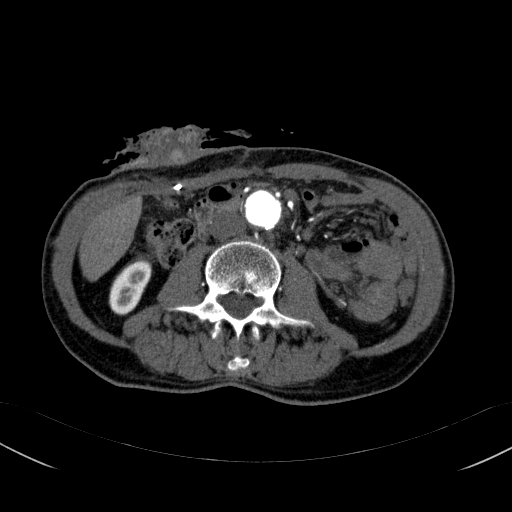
Picture 1: Arterial-phase CT, axial slice, soft-tissue window (W 450, L 110), mean of 3 thin slices.
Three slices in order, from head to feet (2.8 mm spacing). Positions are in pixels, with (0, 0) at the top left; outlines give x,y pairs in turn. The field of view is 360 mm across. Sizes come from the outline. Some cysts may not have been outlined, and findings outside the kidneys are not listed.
Right kidney: 44 mm in long axis; outline (133,261,148,261,151,274,139,303,125,315,115,314,109,305,109,293,115,275).
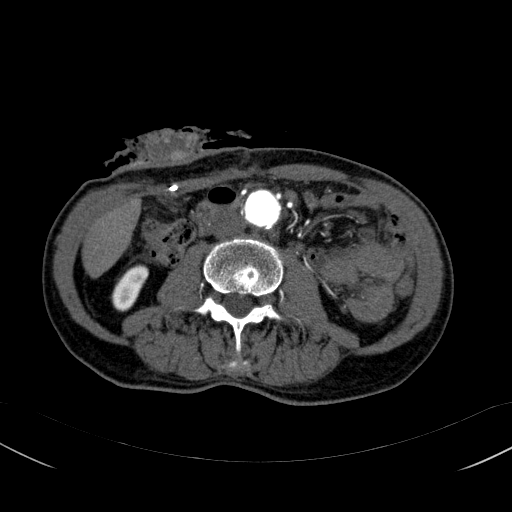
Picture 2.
The right kidney is seen (38 × 19 mm, about 210 HU); outline (136,264,143,264,147,268,148,274,137,299,127,310,117,310,113,306,111,298,117,280,128,268).
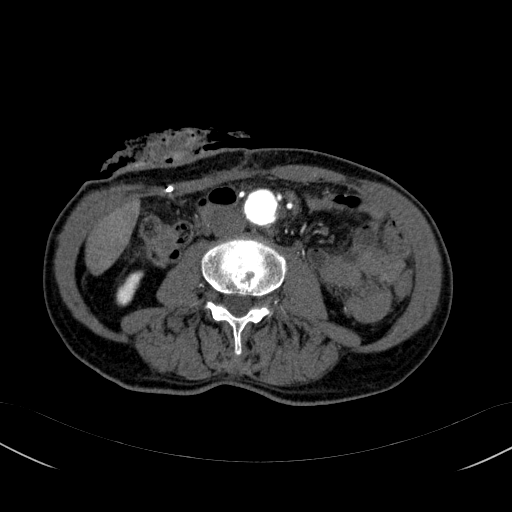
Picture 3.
The picture shows the right kidney, about 195 HU; outline (136,271,142,271,142,276,139,285,135,289,131,301,125,305,118,305,116,300,116,292,118,286,124,282,128,275).